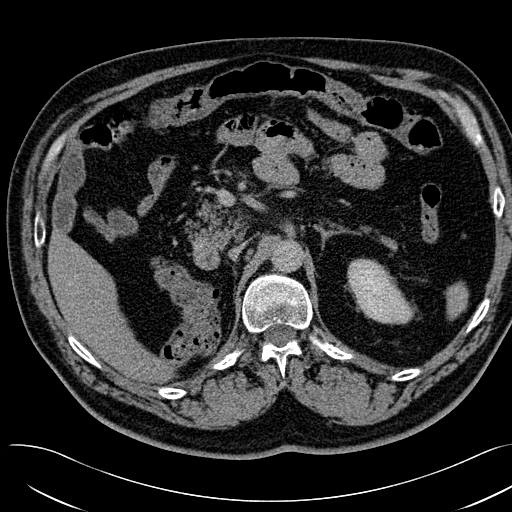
Delayed-phase CT, axial slice, soft-tissue window (W 350, L 50).
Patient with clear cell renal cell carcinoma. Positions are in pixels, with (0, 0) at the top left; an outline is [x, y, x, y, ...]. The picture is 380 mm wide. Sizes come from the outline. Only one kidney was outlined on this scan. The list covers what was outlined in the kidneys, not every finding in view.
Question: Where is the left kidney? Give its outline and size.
Answer: Outline [366, 259, 382, 265, 414, 307, 412, 318, 403, 323, 385, 323, 365, 316, 348, 283, 351, 262], 6.1 × 3.4 cm, about 110 HU.